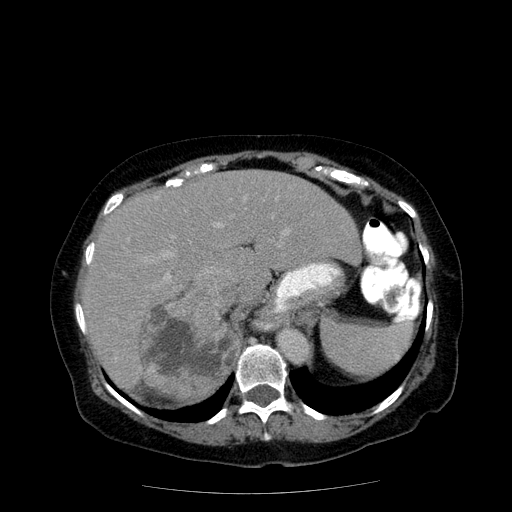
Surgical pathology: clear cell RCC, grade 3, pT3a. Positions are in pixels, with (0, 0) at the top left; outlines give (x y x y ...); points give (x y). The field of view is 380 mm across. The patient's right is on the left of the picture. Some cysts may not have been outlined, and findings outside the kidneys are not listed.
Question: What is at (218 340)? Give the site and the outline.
Answer: Mass in the right kidney, 9.9 × 7.5 cm; outline (202 274 222 276 235 287 233 304 223 315 224 319 241 339 241 348 235 362 223 383 201 398 184 399 163 395 147 383 147 364 143 355 142 340 148 310 180 297).
Axial slice of a contrast-enhanced CT (delayed phase), soft-tissue window.